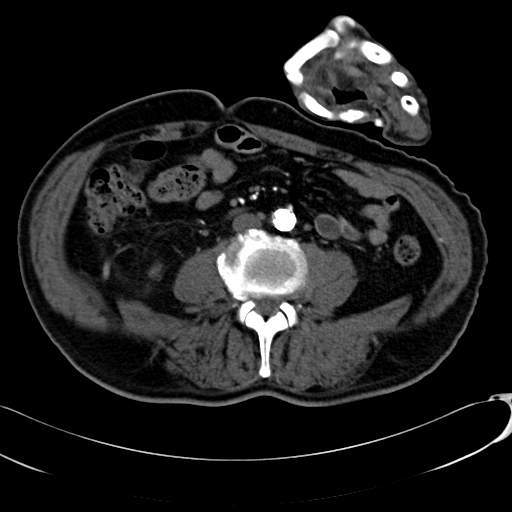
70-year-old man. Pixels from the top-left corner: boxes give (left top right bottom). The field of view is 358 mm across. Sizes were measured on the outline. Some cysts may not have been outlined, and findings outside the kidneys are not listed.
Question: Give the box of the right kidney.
Answer: Box (148 264 161 278), 12 × 8 mm.
Arterial-phase CT, axial slice, soft-tissue window.